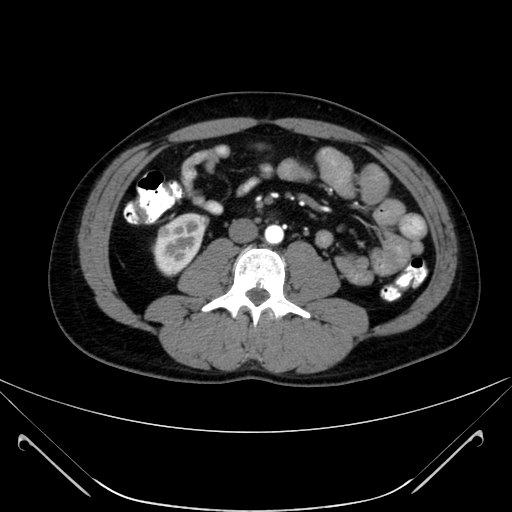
TECHNIQUE: Arterial-phase CT, axial slice, soft-tissue window (W 350, L 50), mean of 3 thin slices.
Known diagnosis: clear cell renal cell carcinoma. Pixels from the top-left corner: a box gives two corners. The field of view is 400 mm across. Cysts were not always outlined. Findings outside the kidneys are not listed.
FINDINGS: The picture shows the right kidney, 5.5 × 3.4 cm; box x1=153 y1=213 x2=205 y2=275.